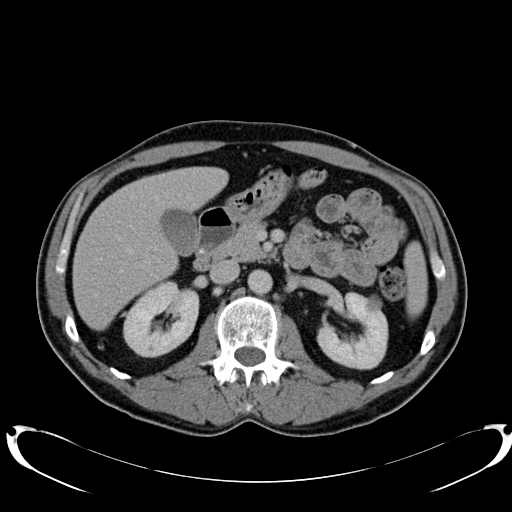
Picture 1: Venous-phase CT, axial slice, soft-tissue window (W 350, L 50).
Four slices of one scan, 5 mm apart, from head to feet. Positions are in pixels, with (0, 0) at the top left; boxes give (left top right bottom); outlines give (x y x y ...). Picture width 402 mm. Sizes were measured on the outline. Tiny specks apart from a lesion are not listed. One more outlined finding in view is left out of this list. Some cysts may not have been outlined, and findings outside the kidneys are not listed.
Right kidney: 69 mm in long axis, mean 115 HU; outline (166 281 175 282 179 288 195 290 199 298 198 316 194 329 180 346 152 357 139 355 128 347 123 336 125 316 144 291). The picture shows the left kidney, 64 × 57 mm; outline (350 291 366 297 366 311 373 313 381 310 387 321 386 351 379 363 371 369 351 368 333 361 322 351 316 340 322 317 325 315 331 325 341 333 361 332 359 324 344 318 332 309 339 295). Mass in the middle part of the left kidney: 15 mm in long axis, mean 45 HU; outline (373 294 380 298 381 307 377 311 370 312 365 309 365 304 367 297).
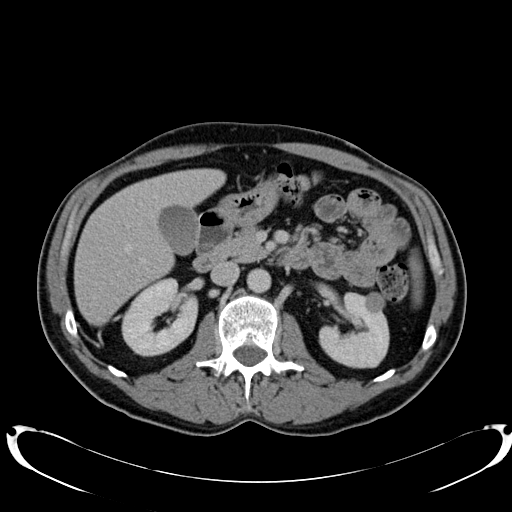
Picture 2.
The picture shows the right kidney, 66 × 53 mm, about 115 HU; outline (174 278 179 288 186 288 197 299 198 311 193 330 169 351 141 355 132 351 122 336 123 314 140 290 161 279). The left kidney is seen (64 × 56 mm, about 110 HU); outline (348 291 364 295 365 310 373 315 382 311 387 321 387 351 380 363 371 368 354 368 337 362 323 351 319 343 321 326 336 323 332 315 342 318 333 306). A mass in the middle part of the left kidney is seen (18 mm in long axis, mean 50 HU); outline (376 292 382 295 385 304 381 311 372 314 365 309 364 302 368 293).
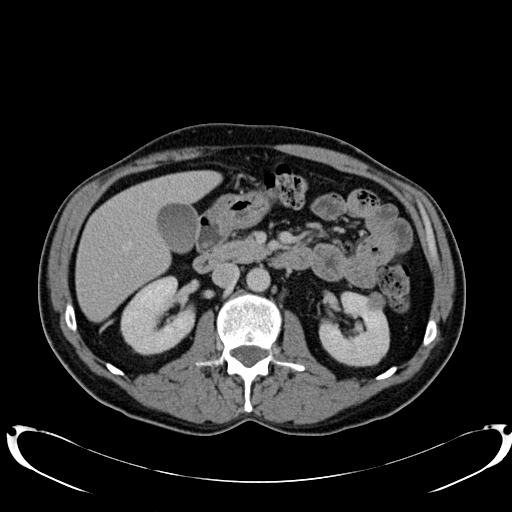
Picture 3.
The picture shows the right kidney, 67 mm in long axis, mean 115 HU; outline (173 276 177 279 179 288 182 288 187 295 188 302 194 306 195 320 192 329 176 346 166 351 142 354 134 351 124 340 120 330 123 310 141 288 161 277). The picture shows the left kidney, 63 mm in long axis; outline (344 291 365 295 366 310 373 313 382 310 386 317 389 329 389 347 374 365 352 366 339 362 324 350 318 332 321 320 327 317 331 303 339 299). A mass in the middle part of the left kidney is seen (18 × 16 mm, averaging 55 HU); outline (372 292 377 292 384 297 385 302 382 309 372 312 366 310 365 304 367 296).
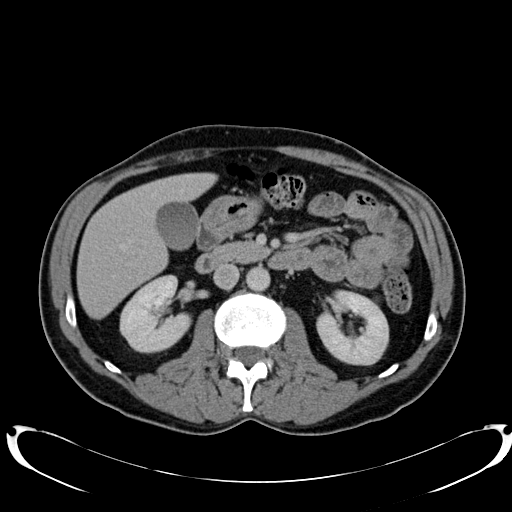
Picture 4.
The right kidney is seen (67 × 52 mm, mean 115 HU); outline (174 275 178 280 178 291 181 290 185 301 182 308 179 300 175 300 170 305 171 312 175 315 184 311 190 314 191 322 178 342 164 350 134 350 119 330 121 311 139 288 160 276). The picture shows the left kidney, 66 mm in long axis, about 115 HU; outline (337 289 350 290 370 298 387 320 388 344 380 358 371 365 354 365 338 360 327 350 316 330 317 317 326 307 330 308 331 294). The picture shows the outer part of the mass in the middle part of the left kidney, 5 × 3 mm; box (374 297 377 303).
Pathology of the mass in the middle part of the left kidney: papillary RCC.